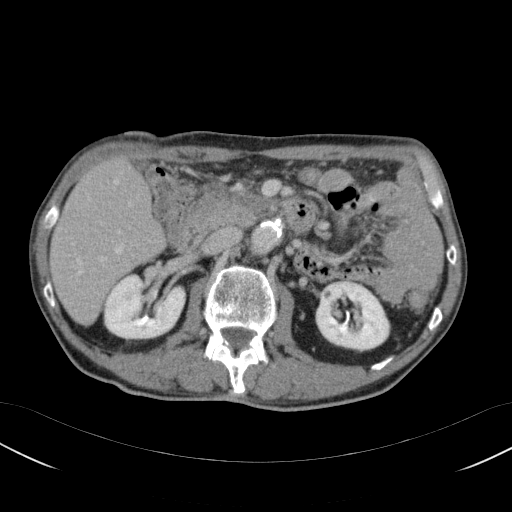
Picture 1: Contrast-enhanced CT, axial slice, soft-tissue window (W 400, L 50).
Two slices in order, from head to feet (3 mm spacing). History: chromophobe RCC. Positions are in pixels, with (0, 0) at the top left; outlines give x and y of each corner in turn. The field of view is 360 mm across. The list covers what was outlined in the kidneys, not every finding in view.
- Right kidney: 62 mm in long axis; <outline>131 274 163 279 159 297 170 282 182 286 186 294 185 303 171 330 144 339 126 339 110 333 103 321 104 304 119 279</outline>
- Left kidney: 57 mm in long axis; <outline>347 280 363 285 378 298 389 324 388 336 380 346 357 351 334 345 321 335 316 322 320 292 326 285</outline>
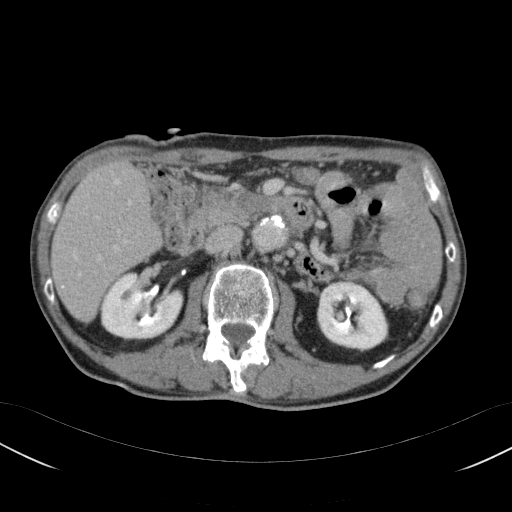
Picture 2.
- Right kidney: 61 × 48 mm; <outline>127 273 150 277 151 283 159 285 159 294 168 284 182 294 182 303 175 320 165 331 154 337 120 337 109 332 101 323 100 311 104 296 117 278</outline>
- Left kidney: 56 mm in long axis; <outline>338 282 364 287 378 300 387 324 386 337 378 345 364 350 337 345 327 339 317 319 319 298 324 287</outline>